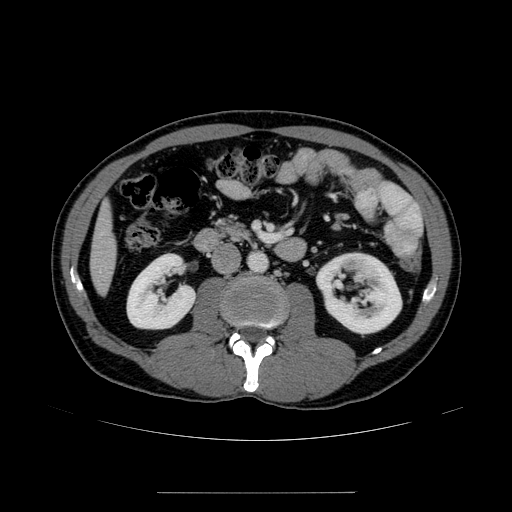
Picture 1: Axial slice of a contrast-enhanced CT, soft-tissue window (W 400, L 90).
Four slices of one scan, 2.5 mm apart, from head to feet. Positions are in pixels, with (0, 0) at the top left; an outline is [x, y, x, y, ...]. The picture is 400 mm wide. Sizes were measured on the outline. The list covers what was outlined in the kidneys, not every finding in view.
The picture shows the right kidney, 66 mm in long axis; outline [166, 253, 178, 254, 184, 263, 185, 272, 182, 275, 167, 277, 167, 280, 173, 280, 164, 292, 169, 296, 179, 282, 184, 281, 195, 291, 192, 307, 179, 323, 168, 328, 145, 329, 133, 326, 126, 311, 127, 297, 133, 279, 157, 256]. Outer part of the mass in the left kidney: 13 × 10 mm; outline [354, 259, 361, 260, 364, 265, 361, 271, 350, 269, 348, 266, 349, 261]. The picture shows the left kidney, 72 mm in long axis; outline [348, 252, 363, 252, 375, 256, 394, 276, 402, 301, 401, 310, 392, 323, 376, 332, 360, 334, 349, 330, 327, 313, 316, 277, 325, 262, 335, 256].
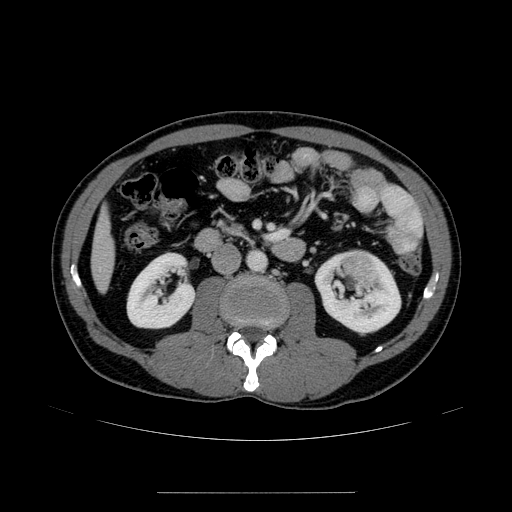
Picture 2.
The picture shows the right kidney, 67 × 49 mm; outline [167, 252, 179, 253, 187, 262, 188, 278, 195, 293, 189, 309, 177, 323, 167, 327, 134, 326, 126, 308, 133, 279, 157, 256]. The picture shows the left kidney, 72 × 61 mm; outline [354, 250, 343, 260, 342, 267, 348, 279, 355, 283, 368, 285, 375, 278, 369, 252, 389, 269, 396, 281, 401, 300, 400, 309, 390, 323, 373, 332, 362, 334, 349, 329, 325, 311, 315, 283, 315, 275, 326, 259, 340, 252]. The outer part of the mass in the left kidney is seen (29 × 24 mm); outline [355, 250, 368, 252, 372, 259, 375, 275, 372, 282, 368, 284, 362, 284, 350, 280, 344, 271, 343, 261, 350, 252].
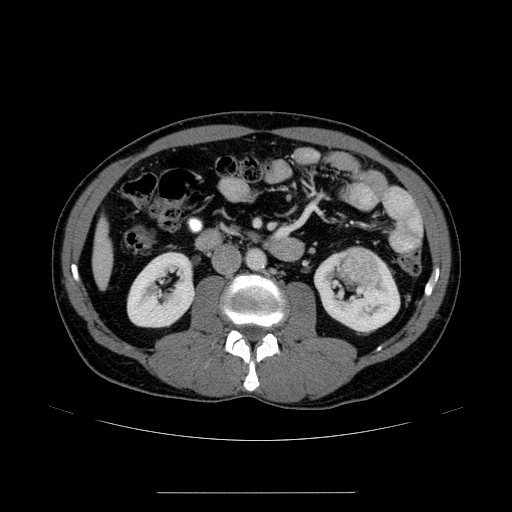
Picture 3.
Right kidney: 68 × 48 mm; outline [179, 252, 186, 255, 192, 265, 194, 289, 189, 307, 179, 320, 167, 326, 147, 327, 134, 324, 127, 313, 127, 299, 135, 277, 150, 260, 162, 253]. The picture shows the left kidney, outline [345, 250, 340, 262, 343, 281, 348, 285, 364, 290, 373, 288, 380, 278, 375, 253, 386, 263, 395, 280, 400, 300, 396, 315, 388, 323, 371, 332, 361, 332, 337, 322, 325, 311, 314, 284, 314, 276, 320, 263, 335, 252]. The edge of the mass in the left kidney is seen (37 mm in long axis); outline [351, 247, 362, 247, 375, 254, 378, 263, 379, 278, 375, 286, 370, 289, 348, 285, 341, 277, 342, 258, 346, 249].
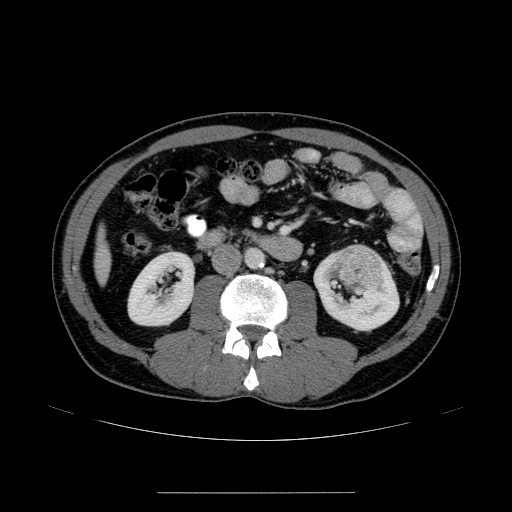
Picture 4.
The right kidney is seen (68 × 47 mm); outline [181, 252, 187, 254, 193, 262, 195, 272, 193, 294, 187, 309, 169, 324, 149, 326, 134, 323, 129, 317, 127, 303, 136, 276, 161, 253]. Left kidney: mean 180 HU; outline [340, 250, 337, 267, 342, 283, 349, 291, 365, 292, 376, 288, 380, 282, 382, 257, 396, 284, 399, 305, 396, 315, 369, 331, 356, 330, 332, 318, 325, 311, 313, 281, 320, 261, 328, 253]. The picture shows a mass in the left kidney, 40 mm in long axis, averaging 135 HU; outline [361, 244, 371, 248, 380, 255, 382, 263, 380, 282, 376, 288, 366, 291, 354, 291, 345, 287, 339, 277, 338, 255, 341, 249, 350, 245].
Pathology of the mass in the left kidney: renal cell carcinoma of the clear cell type.